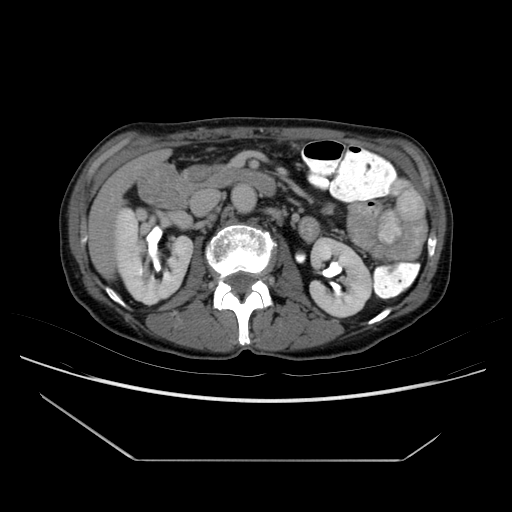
TECHNIQUE: Axial slice of a contrast-enhanced CT, soft-tissue window (W 450, L 110).
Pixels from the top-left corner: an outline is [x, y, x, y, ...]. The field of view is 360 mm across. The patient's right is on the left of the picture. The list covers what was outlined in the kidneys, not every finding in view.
FINDINGS:
1. Right kidney: 72 mm in long axis; outline [125, 207, 140, 207, 145, 210, 147, 221, 155, 230, 162, 231, 158, 245, 164, 254, 168, 254, 164, 247, 167, 237, 170, 235, 186, 235, 192, 241, 192, 254, 181, 284, 169, 297, 155, 304, 148, 305, 134, 300, 126, 289, 117, 269, 115, 219, 117, 211].
2. Left kidney: 59 × 45 mm, about 215 HU; outline [320, 238, 330, 238, 350, 246, 369, 272, 369, 297, 363, 308, 352, 315, 339, 317, 327, 313, 311, 297, 309, 287, 312, 280, 319, 279, 331, 287, 327, 279, 316, 273, 310, 263, 312, 246].